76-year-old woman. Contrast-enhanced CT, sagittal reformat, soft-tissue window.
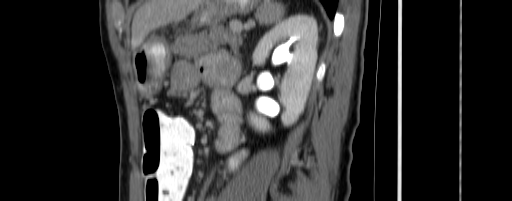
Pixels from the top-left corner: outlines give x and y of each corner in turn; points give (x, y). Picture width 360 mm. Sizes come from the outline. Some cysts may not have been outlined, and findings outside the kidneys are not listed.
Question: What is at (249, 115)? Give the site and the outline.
Answer: Left kidney (part 1 of 2), 2.2 cm in long axis; <outline>248 111 255 111 267 116 272 126 272 130 263 134 256 132 247 123 246 113</outline>.
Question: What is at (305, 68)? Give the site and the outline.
Answer: Left kidney (part 2 of 2), 8.0 × 4.5 cm; <outline>292 15 310 15 314 17 318 31 313 77 300 117 291 125 283 125 274 110 277 90 269 85 264 72 281 75 286 65 272 67 269 58 263 65 257 65 254 63 254 51 260 38 276 24</outline>.